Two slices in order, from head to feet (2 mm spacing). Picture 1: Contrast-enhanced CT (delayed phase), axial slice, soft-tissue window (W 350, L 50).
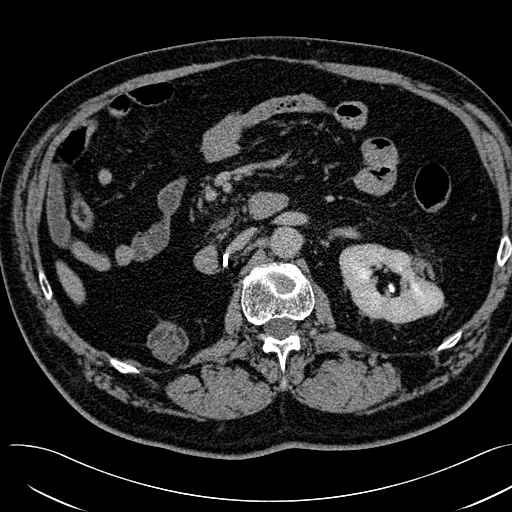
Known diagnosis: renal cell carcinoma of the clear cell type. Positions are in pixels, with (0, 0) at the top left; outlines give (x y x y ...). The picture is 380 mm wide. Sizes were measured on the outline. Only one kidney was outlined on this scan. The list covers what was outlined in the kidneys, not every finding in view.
- Left kidney: 86 × 55 mm, mean 110 HU; outline (362 244 375 244 401 251 411 256 408 267 415 275 433 282 442 290 444 305 432 314 400 323 362 314 345 286 340 256 345 249)
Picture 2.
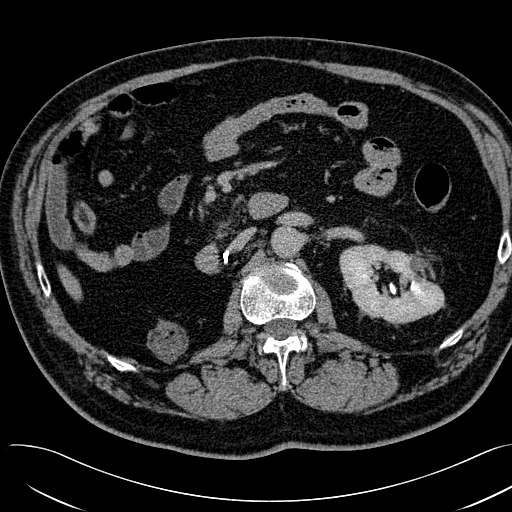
- Left kidney: 86 mm in long axis, averaging 110 HU; outline (362 244 377 245 389 251 395 250 411 255 408 263 410 270 440 286 444 295 444 306 432 314 397 324 381 317 364 314 360 312 351 291 345 285 340 266 341 254 348 248)